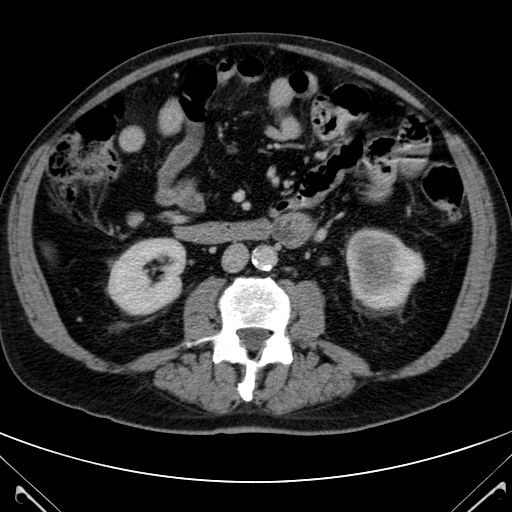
Contrast-enhanced CT (venous phase), axial slice, soft-tissue window.
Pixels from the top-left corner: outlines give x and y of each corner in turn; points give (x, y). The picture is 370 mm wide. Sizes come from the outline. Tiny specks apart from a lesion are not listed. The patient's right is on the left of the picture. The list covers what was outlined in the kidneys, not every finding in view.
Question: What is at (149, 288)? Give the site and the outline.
Answer: Right kidney, 65 × 51 mm; <outline>170 238 179 242 186 254 186 264 180 275 182 290 180 296 167 306 144 316 131 316 121 311 106 289 110 269 118 255 130 245 145 239</outline>.
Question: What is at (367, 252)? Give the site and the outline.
Answer: Outer part of the mass in the left kidney, 46 × 36 mm; <outline>362 229 371 230 377 237 388 241 395 250 393 281 377 290 357 282 347 264 348 243 355 232</outline>.
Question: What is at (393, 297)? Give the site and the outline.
Answer: Left kidney; <outline>364 228 381 229 392 233 419 252 423 260 423 276 413 285 401 307 383 311 373 310 363 306 352 294 349 269 357 282 373 291 378 291 394 281 394 247 389 241 378 237 370 231 371 230</outline>.